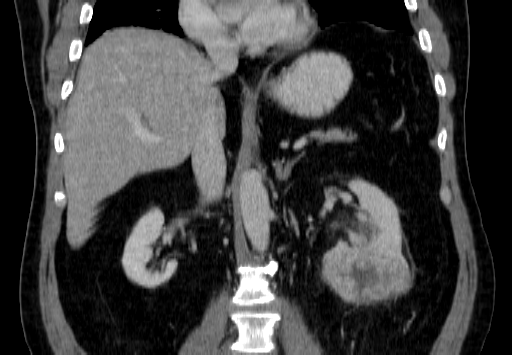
Venous-phase CT, coronal reformat, soft-tissue window (W 400, L 90).
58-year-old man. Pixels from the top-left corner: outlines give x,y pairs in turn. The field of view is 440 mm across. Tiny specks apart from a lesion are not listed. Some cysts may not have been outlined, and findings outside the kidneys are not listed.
- Right kidney: 71 × 49 mm; outline (151,207,158,207,162,212,165,226,173,221,178,226,170,243,162,243,161,239,158,239,153,247,153,255,147,266,159,268,170,259,176,259,177,263,167,281,156,287,143,287,127,278,121,263,122,254,128,236,138,219)
- Left kidney: 83 × 61 mm; outline (353,178,361,178,379,186,394,200,399,210,401,249,374,241,336,243,338,239,346,240,347,233,342,226,335,229,331,225,334,221,353,217,355,210,340,200,336,201,330,208,325,190,334,186,347,191,347,181)
- Tumor in the left kidney: 82 × 57 mm, averaging 90 HU; outline (337,244,386,244,401,251,412,271,413,284,406,293,385,302,351,305,343,301,321,278,323,256)
The tumor in the left kidney proved to be clear cell RCC.